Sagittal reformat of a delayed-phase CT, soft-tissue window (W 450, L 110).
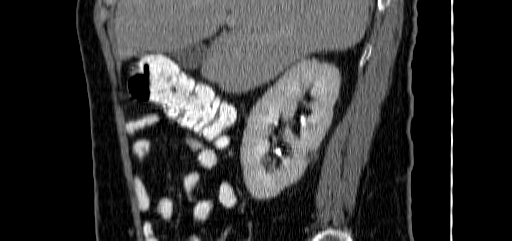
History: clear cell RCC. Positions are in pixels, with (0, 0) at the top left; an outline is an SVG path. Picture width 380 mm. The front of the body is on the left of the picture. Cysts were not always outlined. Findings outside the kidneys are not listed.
- Right kidney: outline M304 59H315L331 63L337 67L341 82L338 98L332 107L331 121L317 149L307 150L304 158L307 163L295 183L274 197L257 199L245 181L240 158L247 119L253 107L269 87L296 63Z